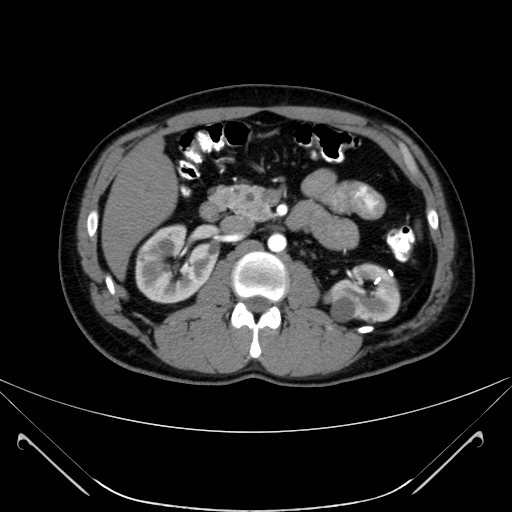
Picture 1: Arterial-phase CT, axial slice, soft-tissue window (W 350, L 50), mean of 3 thin slices.
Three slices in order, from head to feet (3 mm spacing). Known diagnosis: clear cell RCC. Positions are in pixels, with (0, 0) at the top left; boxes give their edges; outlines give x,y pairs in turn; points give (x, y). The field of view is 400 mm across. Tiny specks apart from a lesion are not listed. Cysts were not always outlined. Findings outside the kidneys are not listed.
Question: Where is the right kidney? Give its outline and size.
Answer: Outline (182,225,186,229,187,237,192,234,198,238,190,245,188,252,197,245,208,242,207,252,211,255,218,252,210,276,195,293,176,302,157,302,145,297,136,285,137,252,158,229), 7.0 × 5.9 cm.
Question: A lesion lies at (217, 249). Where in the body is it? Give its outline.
Answer: Cyst in the right kidney, 1.2 × 1.0 cm; outline (215,240,219,243,219,251,210,254,207,250,209,242).
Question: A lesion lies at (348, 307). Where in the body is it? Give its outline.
Answer: Cyst in the lower pole of the left kidney, 2.2 × 1.9 cm; outline (341,297,348,297,354,300,355,304,355,310,352,318,344,322,333,320,330,312,332,303).
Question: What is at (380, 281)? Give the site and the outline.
Answer: Left kidney; outline (369,263,393,274,399,303,391,318,373,323,371,316,367,322,353,318,356,309,354,300,342,296,327,302,324,299,325,294,334,283,347,277,354,266).
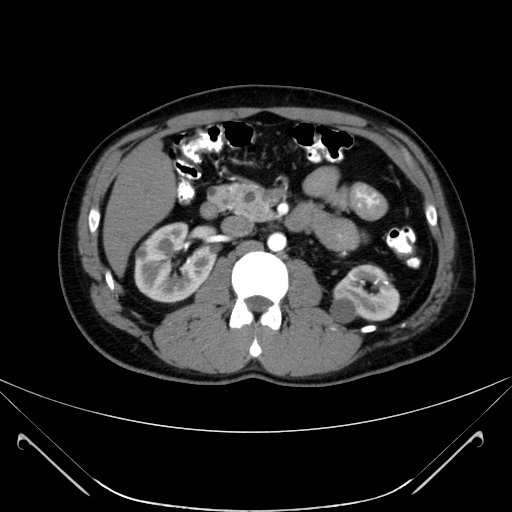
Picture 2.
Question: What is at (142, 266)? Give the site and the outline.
Answer: Right kidney, 6.8 cm in long axis; outline (178,222,184,223,189,231,194,231,199,238,192,240,186,251,179,252,172,258,174,263,179,261,172,272,176,272,180,275,179,268,187,256,204,244,208,244,209,252,216,253,212,268,199,288,185,299,173,302,151,299,141,293,135,284,135,254,139,257,145,255,143,248,145,246,142,243,158,228).
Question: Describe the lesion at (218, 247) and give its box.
Answer: Cyst in the right kidney, 1.1 × 0.8 cm; box (left=209, top=243, right=221, bottom=253).
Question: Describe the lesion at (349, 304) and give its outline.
Answer: Cyst in the lower pole of the left kidney, 2.2 × 2.1 cm; outline (347,297,354,302,356,314,354,319,348,322,336,322,330,314,330,308,333,300).
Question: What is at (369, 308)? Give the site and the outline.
Answer: Left kidney, 5.3 cm in long axis; outline (369,264,382,269,388,276,399,297,396,311,390,317,370,321,356,315,356,304,348,297,333,299,335,286,352,268).
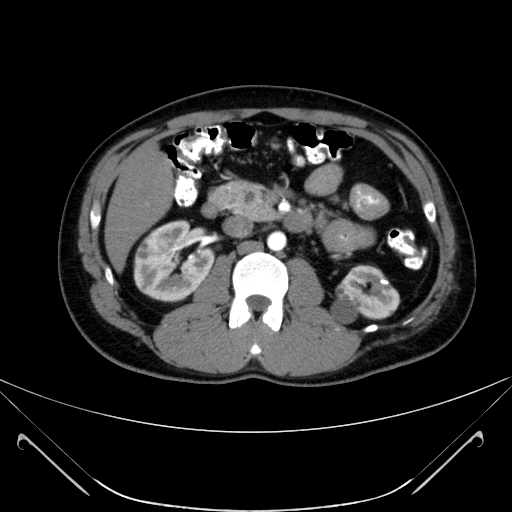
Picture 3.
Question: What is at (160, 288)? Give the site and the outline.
Answer: Right kidney, 6.7 cm in long axis; outline (183,220,213,251,213,263,201,284,184,299,175,301,154,299,140,292,134,282,135,252,139,246,142,250,147,248,147,243,142,241,153,229).
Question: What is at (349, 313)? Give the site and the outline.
Answer: Cyst in the lower pole of the left kidney, 2.9 × 2.4 cm; outline (338,288,342,288,343,294,348,295,350,298,356,300,359,304,356,317,354,320,349,323,338,323,332,317,330,313,330,308,334,300,342,295,336,292,336,290).
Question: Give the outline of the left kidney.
Answer: Outline (359,265,372,266,387,277,399,299,396,310,390,310,390,315,379,319,369,318,358,313,359,304,346,294,338,298,336,293,342,294,344,290,336,288,351,268), 5.1 cm in long axis.